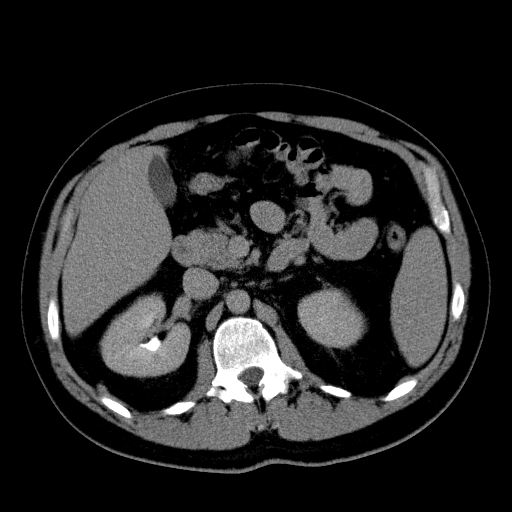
Picture 1: Axial slice of a contrast-enhanced CT (delayed phase), soft-tissue window (W 300, L 70).
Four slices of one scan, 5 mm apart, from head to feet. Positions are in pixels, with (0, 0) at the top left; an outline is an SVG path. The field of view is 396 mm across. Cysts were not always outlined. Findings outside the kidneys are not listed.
FINDINGS:
1. The picture shows the right kidney, 72 mm in long axis, about 95 HU; outline M153 293L160 294L165 304L166 317L174 309L180 316L179 320L189 328L190 339L184 360L174 370L156 376L137 377L112 370L102 357L100 342L112 319L138 298Z.
2. The left kidney is seen (57 × 45 mm, averaging 80 HU); outline M327 287L343 290L362 313L366 324L365 333L354 344L345 348H328L307 335L299 320L298 305L304 296Z.
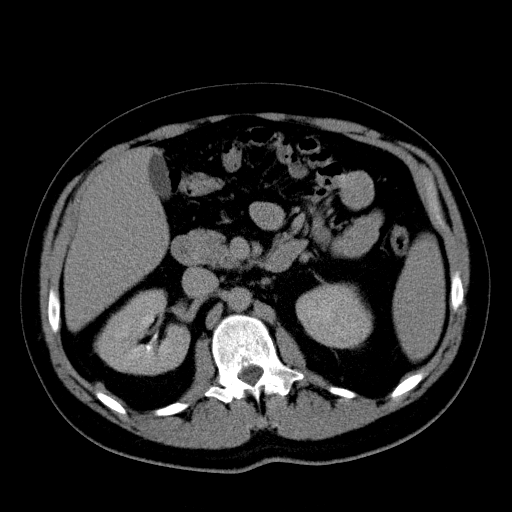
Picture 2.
FINDINGS:
1. The picture shows the right kidney, 76 × 66 mm, averaging 85 HU; outline M153 288L164 290L167 294V306H174L190 335L183 361L172 369L152 375L124 372L109 366L94 351V343L112 314L140 291Z.
2. The left kidney is seen (63 × 52 mm, averaging 85 HU); outline M326 282L353 284L367 304L372 317V329L362 344L354 348H337L322 344L305 333L298 319L295 305L298 297Z.
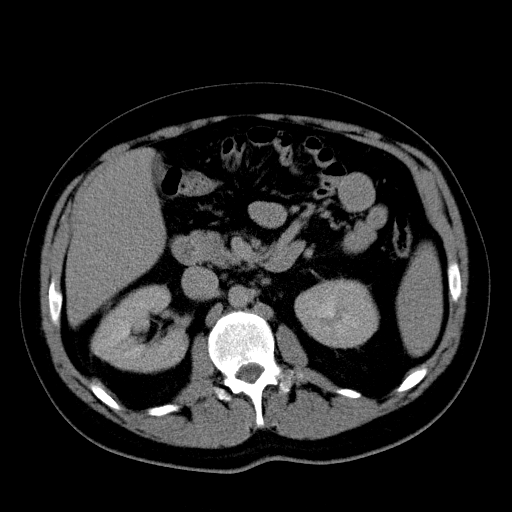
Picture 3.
FINDINGS:
1. Right kidney: 78 × 66 mm, averaging 80 HU; outline M150 284H166L171 294L169 307L180 317L188 338L184 355L175 366L152 372L114 367L92 354L90 340L104 313L135 289Z.
2. The left kidney is seen (68 × 56 mm, averaging 90 HU); outline M341 277L358 280L367 286L379 316L377 329L358 347L335 348L323 344L304 331L296 315L294 304L299 293L326 279Z.
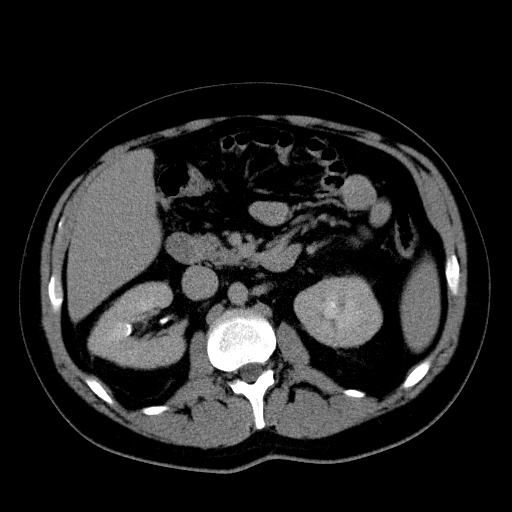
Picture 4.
FINDINGS:
1. The picture shows the right kidney, 81 × 67 mm, about 85 HU; outline M164 281L173 294L171 303L148 320V325L140 335L169 327L174 320L162 325L159 319L167 314H175L184 327L185 349L175 363L152 368L123 367L89 352L87 339L96 322L113 301L144 282Z.
2. The picture shows the left kidney, 71 × 59 mm, about 90 HU; outline M355 274L363 277L380 306L382 323L364 343L335 348L308 335L296 315L294 300L300 291L325 277Z.